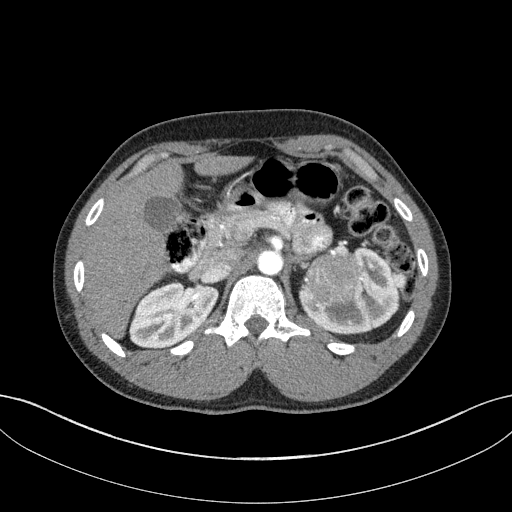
Picture 1: Arterial-phase CT, axial slice, soft-tissue window.
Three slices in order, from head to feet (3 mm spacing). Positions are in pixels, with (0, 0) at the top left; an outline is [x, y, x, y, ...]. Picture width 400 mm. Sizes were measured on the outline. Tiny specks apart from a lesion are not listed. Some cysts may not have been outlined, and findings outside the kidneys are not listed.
- Right kidney: 77 × 45 mm; outline [179, 283, 186, 289, 200, 285, 217, 290, 217, 299, 204, 322, 180, 341, 165, 347, 143, 347, 131, 339, 130, 328, 137, 305, 157, 288]
- Tumor in the left kidney: 47 mm in long axis; outline [326, 252, 348, 252, 355, 256, 361, 270, 354, 300, 327, 306, 314, 299, 305, 283, 305, 276, 315, 257]
- Left kidney: outline [359, 248, 370, 249, 388, 262, 396, 276, 396, 311, 386, 322, 368, 331, 343, 334, 325, 329, 309, 318, 302, 307, 300, 292, 304, 277, 314, 299, 326, 307, 353, 300, 362, 270, 350, 252]
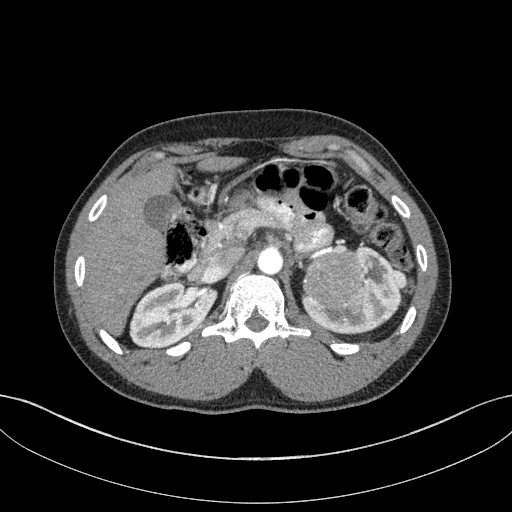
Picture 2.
- Right kidney: 76 mm in long axis; outline [172, 283, 180, 283, 186, 289, 196, 291, 203, 289, 215, 291, 216, 297, 204, 319, 179, 341, 163, 347, 144, 347, 133, 343, 130, 333, 133, 314, 138, 301, 148, 292]
- Tumor in the left kidney: 52 mm in long axis; outline [334, 250, 349, 250, 356, 253, 362, 269, 363, 290, 357, 310, 327, 309, 307, 295, 303, 284, 310, 261]
- Left kidney: outline [363, 246, 371, 248, 384, 256, 396, 271, 400, 301, 396, 311, 384, 323, 359, 333, 335, 332, 312, 320, 303, 306, 303, 286, 307, 295, 324, 308, 356, 311, 362, 300, 363, 269, 353, 251]
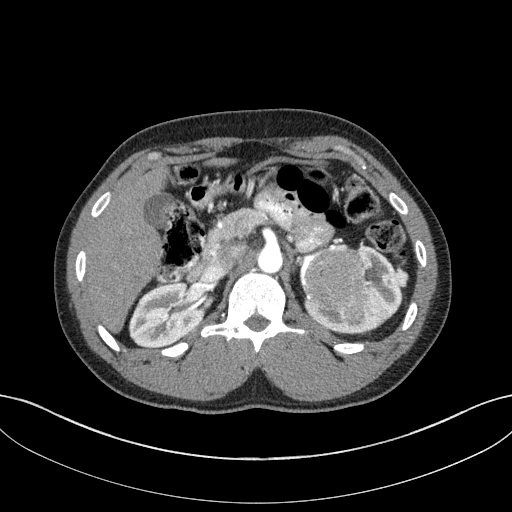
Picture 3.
- Right kidney: 69 × 45 mm; outline [183, 283, 194, 299, 201, 301, 201, 307, 204, 306, 205, 300, 211, 300, 204, 308, 200, 323, 168, 345, 141, 346, 134, 342, 130, 334, 130, 321, 139, 299, 159, 286]
- Tumor in the left kidney: 59 × 51 mm; outline [347, 248, 358, 253, 363, 269, 367, 294, 362, 312, 358, 316, 349, 318, 334, 311, 326, 311, 305, 293, 302, 278, 308, 264, 318, 252, 326, 249]
- Left kidney: outline [361, 246, 371, 247, 386, 256, 396, 271, 401, 300, 396, 312, 384, 323, 362, 333, 337, 332, 318, 323, 306, 310, 304, 303, 305, 294, 326, 312, 334, 312, 350, 319, 362, 313, 368, 293, 363, 264, 354, 250]
Pathology of the tumor in the left kidney: chromophobe RCC.